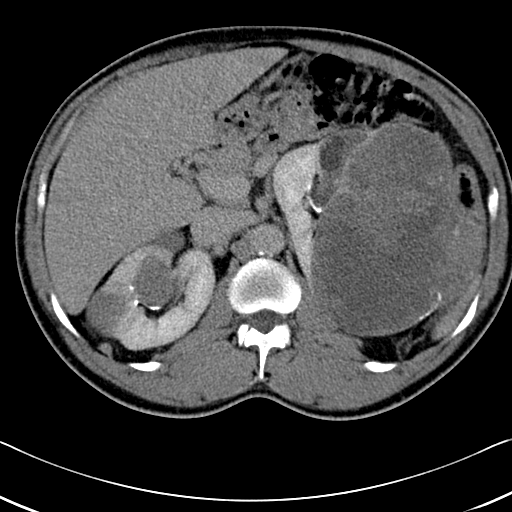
Picture 1: Contrast-enhanced CT (delayed phase), axial slice, soft-tissue window (W 300, L 70).
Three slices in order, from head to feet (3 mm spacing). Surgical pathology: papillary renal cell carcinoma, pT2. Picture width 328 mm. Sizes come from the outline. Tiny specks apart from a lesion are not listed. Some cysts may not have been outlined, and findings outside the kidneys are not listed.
The right kidney (part 1 of 2) is seen. The picture shows the right kidney (part 2 of 2), averaging 115 HU. The left kidney is seen. Left renal mass: 142 × 116 mm, about 40 HU.
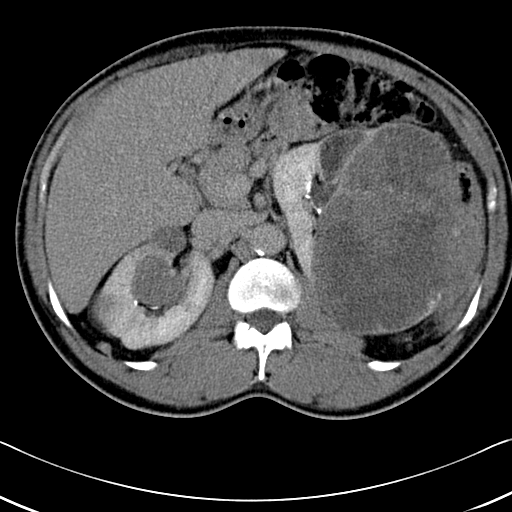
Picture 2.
The right kidney is seen (about 115 HU). The left kidney is seen. Left renal mass: 141 mm in long axis, about 40 HU.
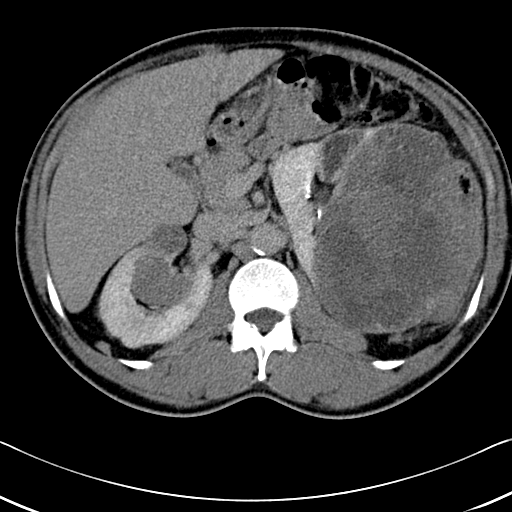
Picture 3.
The picture shows the right kidney, mean 115 HU. The left kidney is seen (averaging 120 HU). Left renal mass: 141 × 117 mm, mean 40 HU.